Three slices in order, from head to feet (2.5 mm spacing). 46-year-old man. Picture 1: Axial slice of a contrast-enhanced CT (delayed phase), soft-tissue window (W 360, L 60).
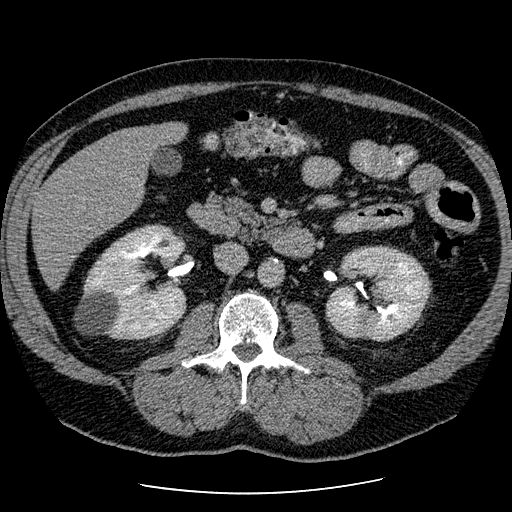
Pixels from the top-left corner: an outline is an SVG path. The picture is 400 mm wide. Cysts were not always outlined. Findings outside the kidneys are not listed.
The picture shows a right renal cyst, 41 × 33 mm, about 15 HU; outline M100 289L112 292L118 298L120 311L112 328L104 334L90 335L81 333L77 329L73 318L76 308L82 298L92 291Z. Right kidney: 98 mm in long axis, about 140 HU; outline M156 224L171 228L180 236L185 246L178 260H181L183 255L185 258V274L181 280L180 286L185 298L184 312L177 323L156 336L142 339H116L110 337L107 333L115 324L121 311L119 298L112 291L100 288L83 296L88 271L113 241L135 228Z. Outer part of the tumor in the middle part of the left kidney: 16 mm in long axis; outline M368 312L373 313L378 320L373 326L363 327L358 323L359 315Z. The picture shows the left kidney, 87 × 76 mm; outline M385 246L410 254L420 262L431 282V291L419 321L386 341L346 337L338 333L325 316V304L330 294L343 283L335 280L343 257L361 247Z.
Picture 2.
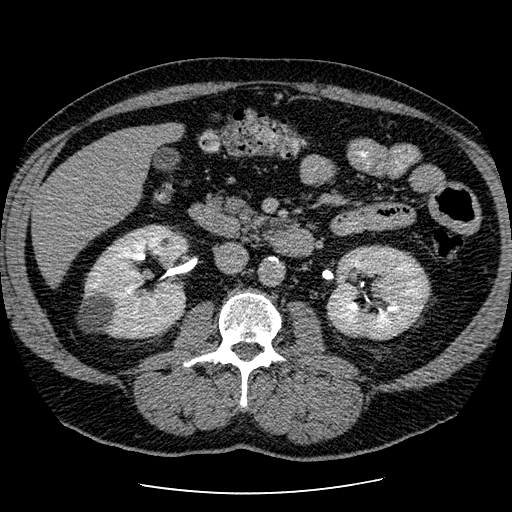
The picture shows a right renal cyst, 36 × 28 mm, averaging 15 HU; outline M94 292H105L115 298L116 301V308L112 323L103 333H86L78 324L77 320L82 301L84 298Z. The picture shows the right kidney, 98 × 80 mm, mean 130 HU; outline M155 224L180 232L188 245L185 266L187 273L181 279L184 282L185 306L180 318L166 331L153 336L131 339L109 336L106 331L115 317V298L98 290L84 296L85 278L98 256L115 239L136 228Z. The picture shows the left kidney, 86 × 76 mm; outline M379 245L409 253L420 264L430 283V295L417 321L389 339L348 336L338 331L327 318L326 305L336 287L334 279L338 262L346 253L359 247Z.
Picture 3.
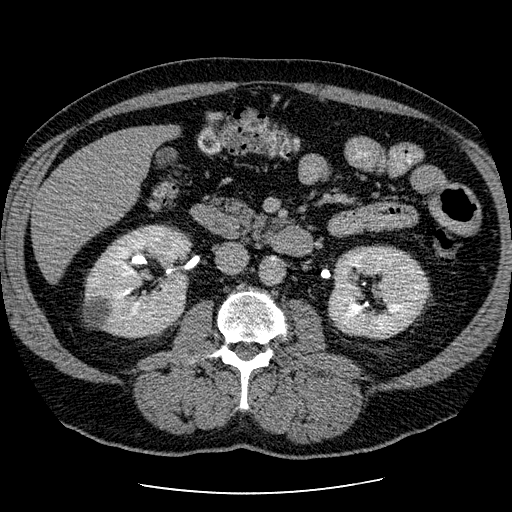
The picture shows the outer part of the right renal cyst, 28 × 23 mm; outline M97 296L108 298L112 309L107 322L99 328L87 327L83 319L85 301Z. The picture shows the right kidney, 99 × 79 mm, about 125 HU; outline M162 225L180 230L188 237L191 246L187 255L188 285L180 317L161 332L141 337L119 336L101 329L113 310L109 300L101 295L85 299L86 276L100 255L115 239L136 228Z. The picture shows the left kidney, 83 × 75 mm, mean 125 HU; outline M389 246L406 252L419 262L427 277L430 294L420 315L405 329L387 338L349 335L338 329L328 315V301L334 286V265L342 253L356 247Z.